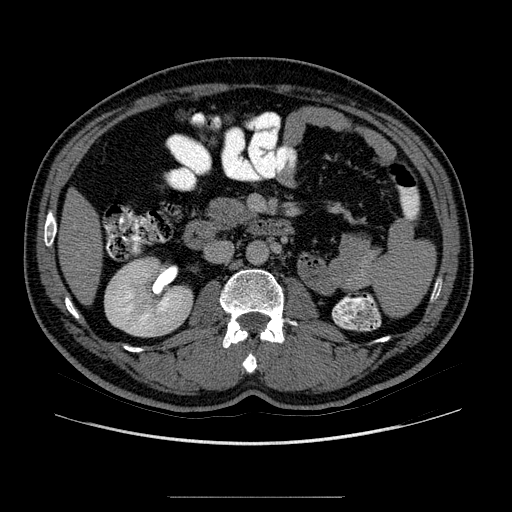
Picture 1: Axial slice of a delayed-phase CT, soft-tissue window (W 450, L 110), mean of 5 thin slices.
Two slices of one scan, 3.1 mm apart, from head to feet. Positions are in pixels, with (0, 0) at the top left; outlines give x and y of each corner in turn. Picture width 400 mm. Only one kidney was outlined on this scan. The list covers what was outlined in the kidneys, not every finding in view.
FINDINGS: The right kidney is seen (70 × 63 mm, averaging 190 HU); <outline>156 258 175 276 171 284 184 284 192 291 192 304 185 319 163 335 135 336 109 323 106 315 104 300 109 281 119 269 135 259</outline>.
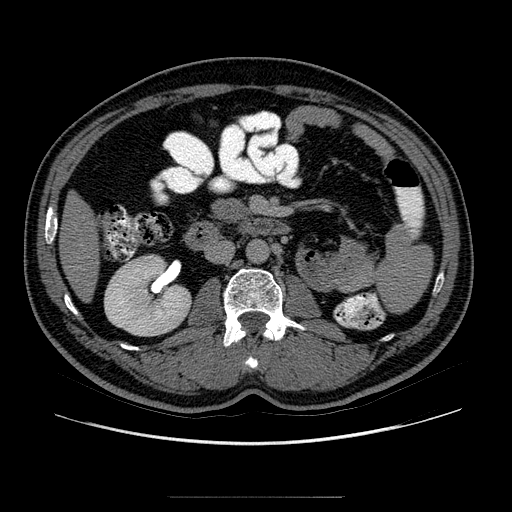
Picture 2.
FINDINGS: Right kidney: 69 × 64 mm, averaging 185 HU; <outline>154 254 166 262 169 272 176 276 174 282 188 289 191 302 185 318 176 327 158 335 140 336 109 322 104 306 105 293 109 280 122 265 134 258</outline>.